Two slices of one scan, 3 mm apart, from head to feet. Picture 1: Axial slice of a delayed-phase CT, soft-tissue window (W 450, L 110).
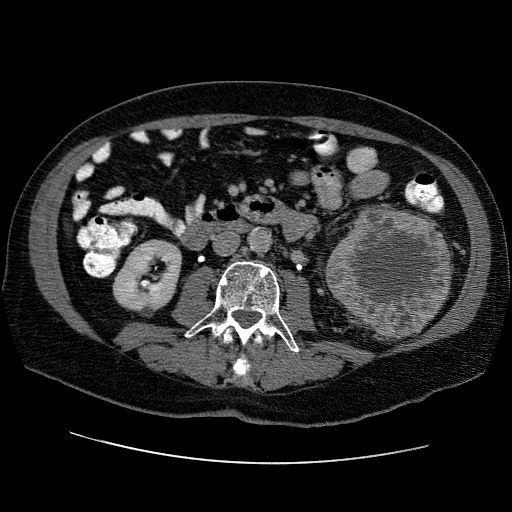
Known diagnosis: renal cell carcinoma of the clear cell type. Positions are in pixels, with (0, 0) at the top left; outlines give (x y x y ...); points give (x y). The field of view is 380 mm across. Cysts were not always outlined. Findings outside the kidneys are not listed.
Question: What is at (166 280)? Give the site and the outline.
Answer: Right kidney, 60 × 46 mm, averaging 160 HU; outline (152 239 165 240 175 245 180 252 181 263 170 300 155 310 148 304 138 310 120 305 114 297 113 284 130 252).
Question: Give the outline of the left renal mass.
Answer: Outline (366 206 393 207 429 217 435 220 435 228 442 233 451 253 453 269 448 298 420 331 399 339 386 339 363 324 332 296 326 283 324 270 332 250 346 236 359 211), 102 × 96 mm, mean 65 HU.
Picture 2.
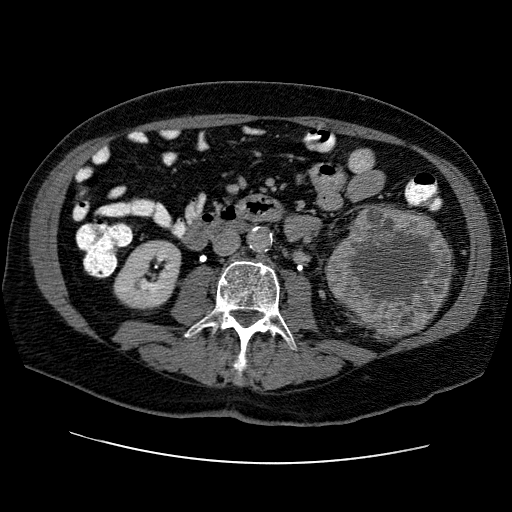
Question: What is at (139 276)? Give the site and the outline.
Answer: Right kidney, 58 × 44 mm, averaging 155 HU; outline (152 240 165 240 172 244 180 253 180 264 168 299 152 308 131 307 116 296 113 286 130 253).
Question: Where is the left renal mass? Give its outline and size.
Answer: Outline (369 204 390 205 429 216 435 221 436 228 442 233 452 252 453 270 448 293 442 306 424 327 397 338 384 337 358 320 333 297 326 278 325 267 334 247 348 235 359 210), 102 × 96 mm, averaging 65 HU.